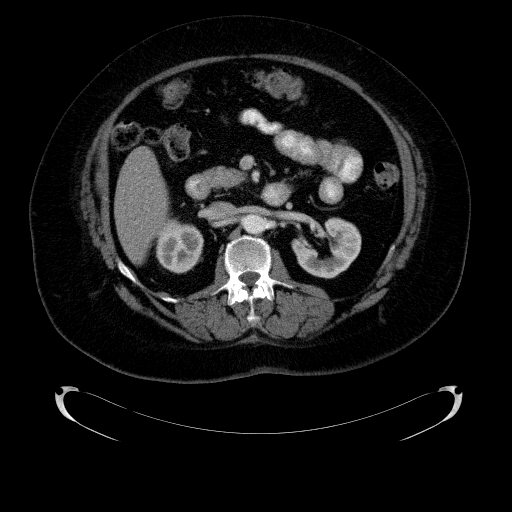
Picture 1: Axial slice of a contrast-enhanced CT, soft-tissue window (W 400, L 90).
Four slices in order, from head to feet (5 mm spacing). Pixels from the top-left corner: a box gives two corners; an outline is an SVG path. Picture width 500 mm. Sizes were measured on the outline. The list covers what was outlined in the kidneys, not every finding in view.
Right kidney: 55 × 48 mm; outline M171 219L196 227L203 238L198 261L183 273H175L161 266L155 251L159 234Z. The picture shows the left kidney, outline M334 217L353 224L359 231L361 242L359 253L347 269L328 278L315 276L300 266L291 246L292 239L303 237L322 260L332 254L328 239L315 234L317 227L323 226L325 221Z.
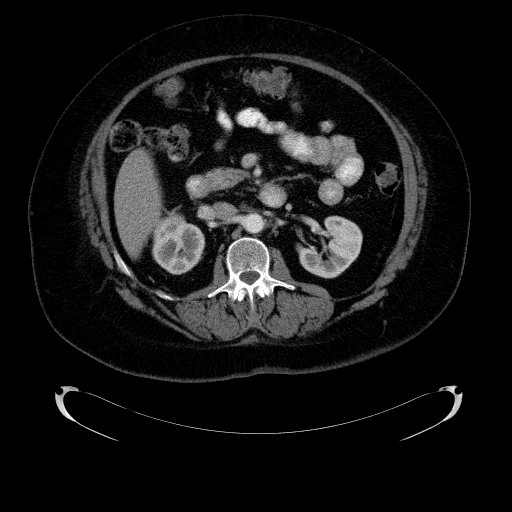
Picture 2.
The right kidney is seen (63 × 53 mm); outline M172 211L181 214L187 222L199 227L204 237L200 259L186 272L179 274L170 273L160 266L151 252L155 228L161 218Z. Left kidney: 68 × 51 mm; outline M338 216L359 227L362 235L359 253L338 276L328 278L318 276L302 266L296 245L312 246L318 252L322 251L323 244L317 230L319 227L325 229L324 222L326 217Z.
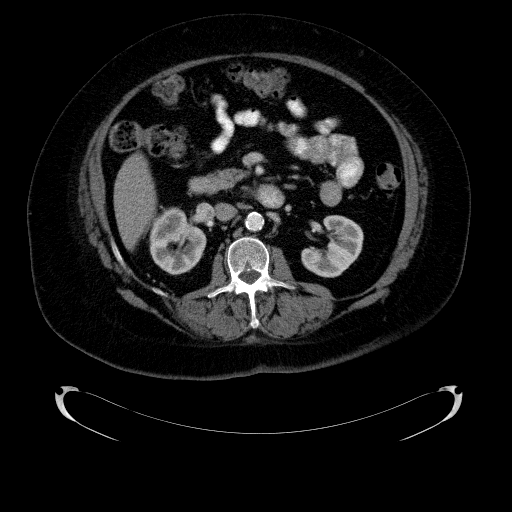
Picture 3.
The right kidney is seen (67 mm in long axis); outline M168 207H178L203 231L206 238L200 260L190 270L178 274H171L161 269L154 262L149 249L152 223Z. The picture shows the left kidney, 68 × 51 mm; outline M331 215L346 217L359 225L362 230V247L358 256L337 276H321L307 269L301 259L302 250L313 247L326 250L330 241L326 234L317 231L321 227L326 230L323 219Z.
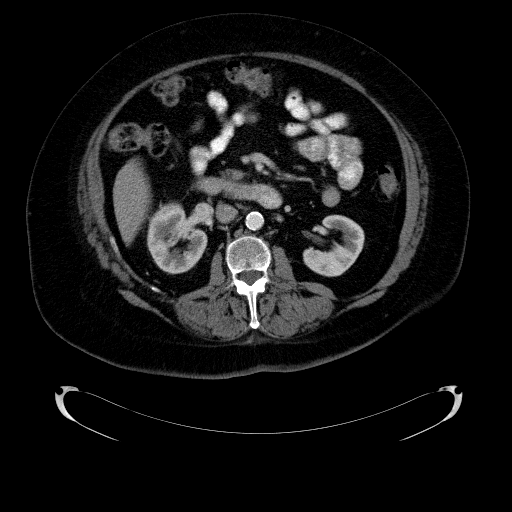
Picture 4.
The right kidney is seen (71 mm in long axis); outline M170 202L181 204L186 216H192L196 227L206 234V246L200 258L182 273H169L154 262L147 243L148 225L152 215L162 204Z. Left kidney (part 1 of 2): 10 × 5 mm; box x1=313 y1=237 x2=322 y2=242. The picture shows the left kidney (part 2 of 2), outline M336 214L359 224L364 239L361 251L348 269L337 276H325L306 266L303 261V251L310 247L327 251L333 242L342 243L340 230L330 229L325 234L319 232L323 218Z.